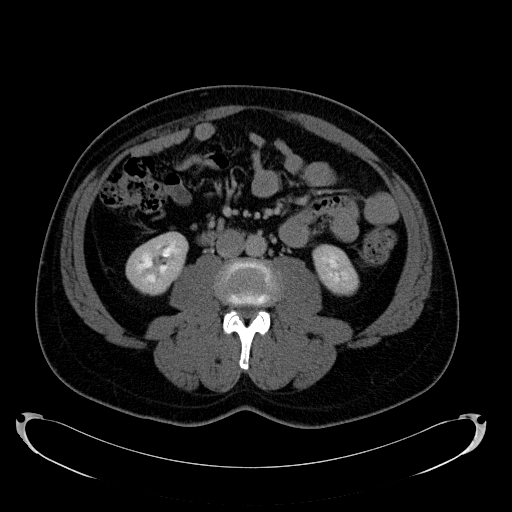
Picture 1: Contrast-enhanced CT, axial slice, soft-tissue window.
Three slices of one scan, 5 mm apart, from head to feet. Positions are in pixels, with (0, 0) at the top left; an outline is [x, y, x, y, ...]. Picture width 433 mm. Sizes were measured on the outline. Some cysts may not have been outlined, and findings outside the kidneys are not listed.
The picture shows the right kidney, 6.2 cm in long axis; outline [164, 232, 182, 233, 187, 240, 188, 249, 184, 266, 177, 279, 163, 293, 150, 295, 139, 293, 130, 284, 125, 274, 125, 265, 132, 251]. The picture shows the left kidney, 5.3 cm in long axis; outline [320, 244, 330, 244, 339, 247, 348, 255, 359, 280, 359, 286, 356, 293, 348, 296, 337, 295, 332, 293, 320, 283, 312, 259, 311, 254, 314, 247].
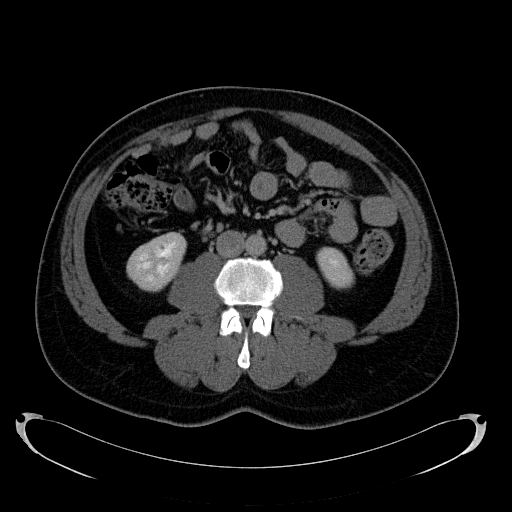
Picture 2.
Right kidney: 5.9 cm in long axis; outline [179, 232, 186, 241, 186, 247, 174, 278, 156, 292, 139, 288, 126, 272, 131, 252, 161, 234]. Left kidney: 4.3 × 2.6 cm; outline [319, 247, 334, 247, 340, 249, 354, 273, 355, 281, 353, 286, 342, 289, 336, 289, 329, 286, 323, 278, 316, 261, 316, 253].
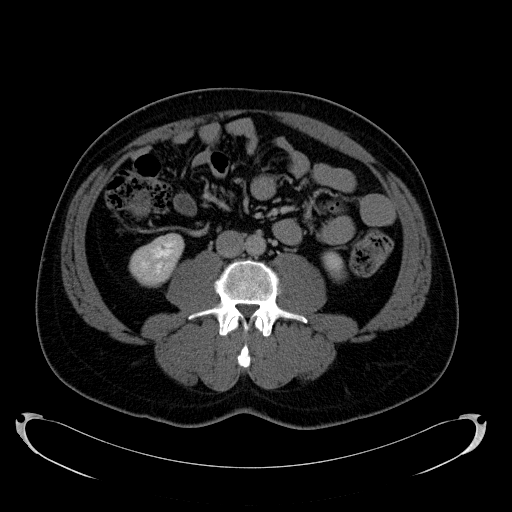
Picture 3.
Right kidney: 5.5 × 3.8 cm; outline [169, 232, 179, 233, 184, 240, 184, 249, 171, 277, 157, 287, 140, 286, 130, 274, 128, 266, 130, 256, 138, 247]. The picture shows the left kidney, 3.1 × 1.8 cm; outline [327, 249, 333, 249, 336, 251, 343, 260, 347, 271, 347, 277, 343, 282, 338, 283, 333, 282, 328, 277, 322, 264, 320, 256].